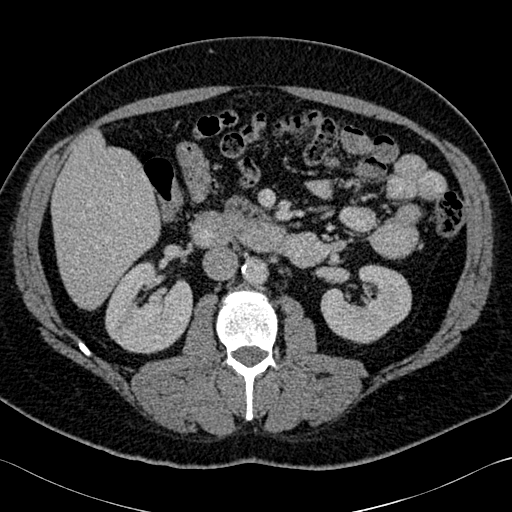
Picture 1: Contrast-enhanced CT, axial slice, soft-tissue window (W 350, L 50).
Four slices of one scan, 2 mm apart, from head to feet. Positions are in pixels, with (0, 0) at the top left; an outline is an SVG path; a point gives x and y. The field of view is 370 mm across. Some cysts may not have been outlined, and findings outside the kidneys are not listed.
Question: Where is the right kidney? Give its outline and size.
Answer: Outline M150 262L154 265L158 282L149 289L139 291L135 300L140 307L146 302L149 295L160 288L169 290L181 279L190 287L192 307L184 330L170 345L154 352H136L123 348L110 337L105 322L106 311L121 278L136 265Z, 6.9 × 6.0 cm, about 95 HU.
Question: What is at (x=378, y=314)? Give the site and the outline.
Answer: Left kidney, 6.7 cm in long axis, averaging 95 HU; outline M376 265L401 274L410 288L411 303L406 316L379 337L365 343L341 336L330 328L321 308L322 297L327 291L337 288L349 302L362 306L366 300L375 297L376 289L359 277V270L362 267Z.
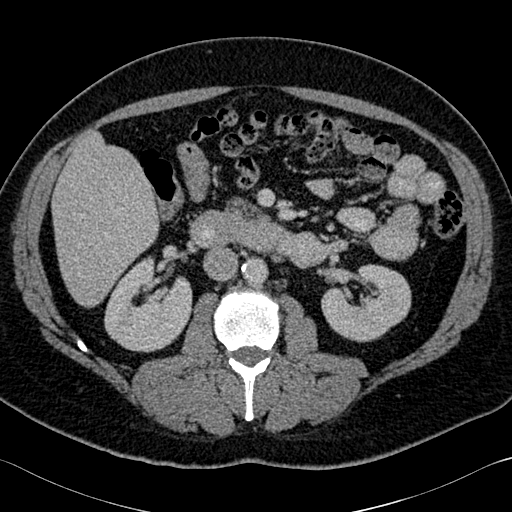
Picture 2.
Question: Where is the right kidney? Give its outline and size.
Answer: Outline M150 257L153 260L156 283L151 289H142L132 300L136 305L142 304L148 295L161 288L170 287L179 277L185 278L189 283L192 297L188 320L181 333L163 348L146 352L123 347L111 338L105 327V314L119 281L142 260Z, 6.9 × 6.0 cm, about 95 HU.
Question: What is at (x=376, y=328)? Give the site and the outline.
Answer: Left kidney, 6.6 cm in long axis, mean 95 HU; outline M367 265L382 266L403 275L409 286L411 300L406 316L380 336L368 340L352 339L335 332L322 310L321 300L330 288H339L349 302L359 306L376 295L375 287L360 278L359 269Z.
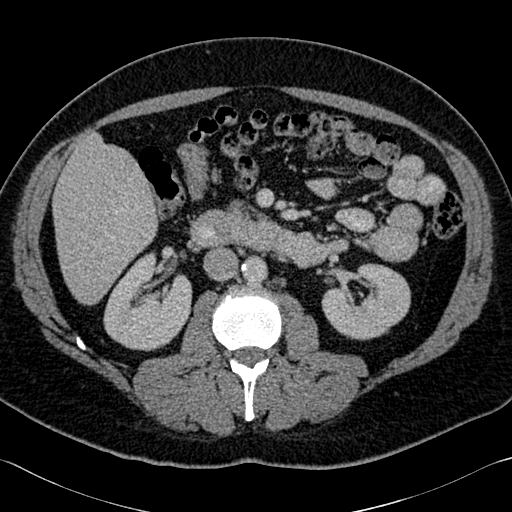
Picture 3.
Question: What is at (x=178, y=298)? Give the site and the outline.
Answer: Right kidney, 7.1 × 6.0 cm, about 95 HU; outline M153 253L155 257L154 274L149 282V287L144 288L136 300L161 291L180 274L188 278L191 285L190 309L181 330L168 343L150 350L134 349L122 345L107 333L104 315L108 300L120 279L139 258Z.
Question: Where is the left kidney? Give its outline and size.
Answer: Outline M366 264L381 265L400 274L406 281L410 302L406 314L377 336L362 339L338 332L323 310L322 300L325 293L331 288L343 287L353 302L359 304L375 292L367 281L359 277V267Z, 6.5 × 5.3 cm, averaging 95 HU.
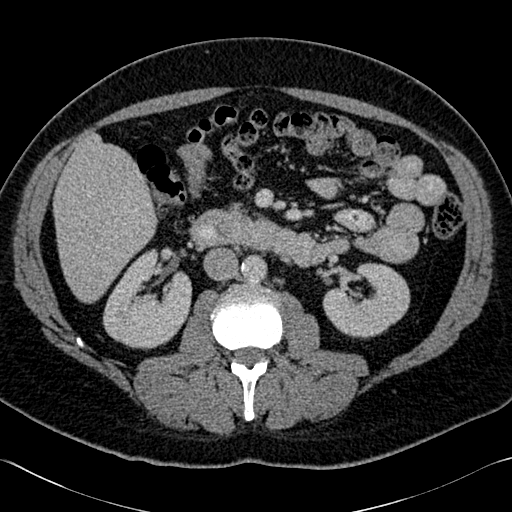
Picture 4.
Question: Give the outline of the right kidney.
Answer: Outline M154 250L157 253L156 270L143 282L137 297L156 295L161 301L164 287L174 272L180 271L190 280V303L184 321L164 343L151 348L132 347L107 333L103 322L104 310L122 275L140 255Z, 7.2 × 5.8 cm, about 100 HU.
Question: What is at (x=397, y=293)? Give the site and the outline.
Answer: Left kidney, 6.3 × 5.2 cm, about 95 HU; outline M369 263L389 267L404 278L408 287L409 302L402 317L381 332L369 336H356L337 329L325 311L323 302L325 294L343 285L349 296L357 301L372 296L375 292L365 278L357 277L358 267Z.